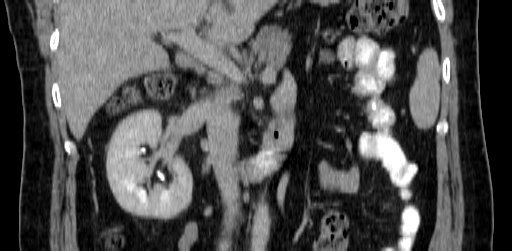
Coronal reformat of a delayed-phase CT, soft-tissue window.
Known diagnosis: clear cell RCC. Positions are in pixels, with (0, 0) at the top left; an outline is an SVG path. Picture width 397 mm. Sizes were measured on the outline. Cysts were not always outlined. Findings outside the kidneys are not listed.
The picture shows the right kidney, 89 × 64 mm; outline M137 109L158 110L162 116L163 128L167 119H174L180 137L177 153L182 155L190 168L192 188L190 205L172 218H143L130 214L118 204L109 186L105 172V145L120 119Z.